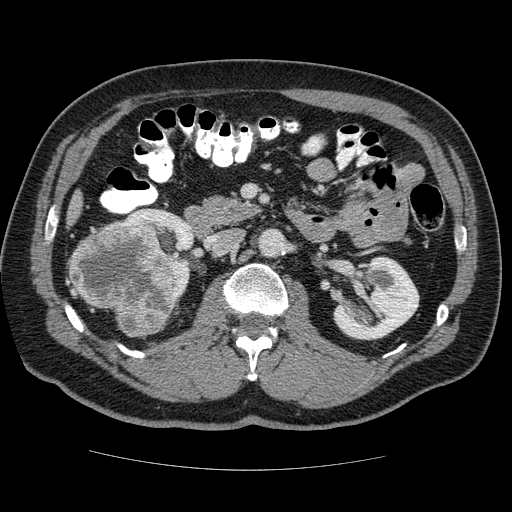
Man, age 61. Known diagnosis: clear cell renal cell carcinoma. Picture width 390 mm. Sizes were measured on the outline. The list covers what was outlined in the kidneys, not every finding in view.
FINDINGS:
1. Right renal mass: 92 × 76 mm, mean 75 HU.
2. The right kidney is seen.
3. The left kidney is seen.
4. Outer part of the left renal cyst: 19 × 14 mm.
Axial slice of a contrast-enhanced CT (venous phase), soft-tissue window (W 400, L 50).